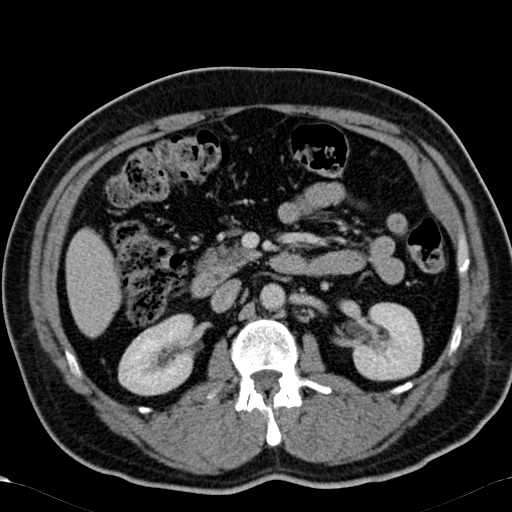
Picture 1: Contrast-enhanced CT, axial slice, soft-tissue window.
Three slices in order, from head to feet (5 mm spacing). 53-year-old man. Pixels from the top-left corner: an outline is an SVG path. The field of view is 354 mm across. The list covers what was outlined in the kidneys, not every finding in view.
| Finding | Details | Position |
|---|---|---|
| Right kidney | 69 × 45 mm | outline M177 313H188L193 316L197 340L192 369L184 382L165 393L153 395L137 394L121 385L118 379L119 362L133 338Z |
| Left kidney | 58 × 56 mm | outline M388 302L406 307L419 325L423 342L421 363L418 371L405 378L378 381L367 378L357 371L352 360V350L345 344L346 337L350 336L347 330L348 326L360 316H367L370 306L376 303Z |
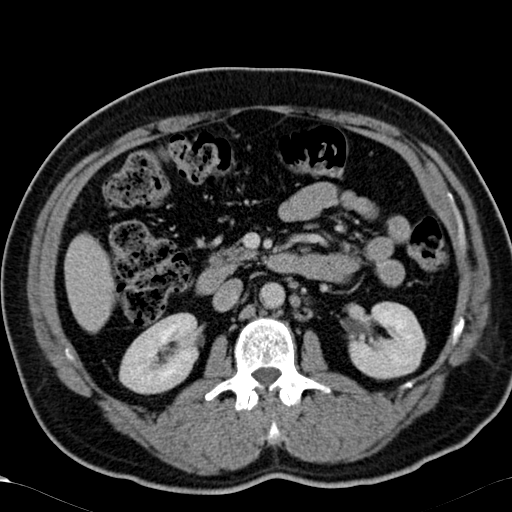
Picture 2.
| Finding | Details | Position |
|---|---|---|
| Right kidney | 69 mm in long axis | outline M180 312L190 313L196 320L200 334L197 357L186 378L166 391L153 394L134 392L120 383V363L134 339L159 320Z |
| Left kidney | 56 mm in long axis | outline M382 302L398 303L412 310L425 340L419 367L410 373L388 379H376L359 371L351 362L348 350L350 325L364 313L368 314L375 304Z |
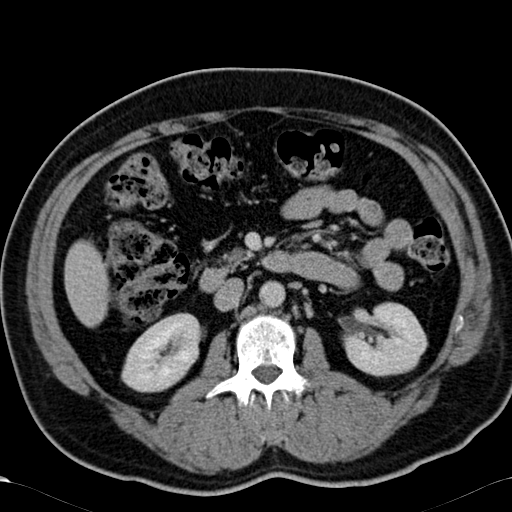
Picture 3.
| Finding | Details | Position |
|---|---|---|
| Right kidney | 67 mm in long axis | outline M180 312L190 313L199 322L201 329L197 346L199 354L177 383L162 391L141 392L121 379V371L130 347L150 326Z |
| Left kidney | 59 × 52 mm | outline M386 302L397 303L413 312L425 334L427 344L417 365L406 372L382 376L358 369L346 354L343 343L345 328L364 311L371 315L373 308Z |